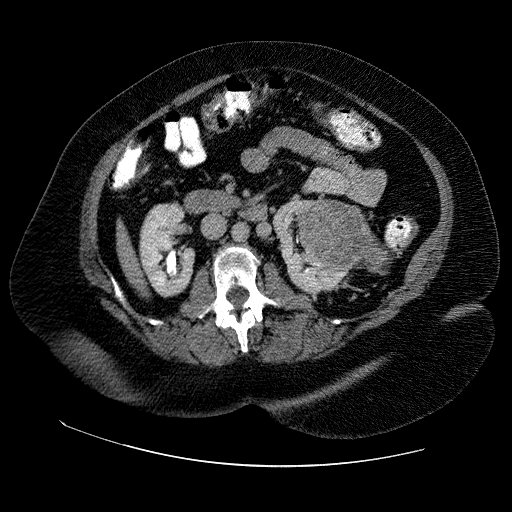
Contrast-enhanced CT (delayed phase), axial slice, soft-tissue window (W 400, L 90).
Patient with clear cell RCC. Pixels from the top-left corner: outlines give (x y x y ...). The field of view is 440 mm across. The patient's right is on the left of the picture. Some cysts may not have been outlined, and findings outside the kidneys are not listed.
- Right kidney: 8.2 cm in long axis; outline (176 203 183 211 181 222 186 224 187 232 174 247 187 244 193 249 195 256 188 284 182 291 164 297 155 291 142 267 140 233 149 210 158 204)
- Left kidney: mean 135 HU; outline (294 200 312 201 299 212 297 227 292 232 294 236 297 230 299 250 304 251 311 262 326 270 345 271 351 268 332 291 320 291 314 296 292 283 272 223 278 208)
- Left renal mass: 9.2 × 6.1 cm, mean 80 HU; outline (326 199 357 205 365 216 370 230 390 254 387 273 374 271 362 263 356 264 345 270 334 270 311 262 299 239 297 220 299 212 313 201)